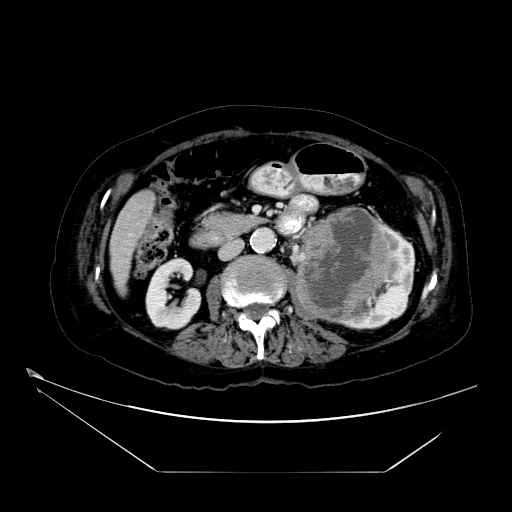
Picture 1: Axial slice of a contrast-enhanced CT, soft-tissue window.
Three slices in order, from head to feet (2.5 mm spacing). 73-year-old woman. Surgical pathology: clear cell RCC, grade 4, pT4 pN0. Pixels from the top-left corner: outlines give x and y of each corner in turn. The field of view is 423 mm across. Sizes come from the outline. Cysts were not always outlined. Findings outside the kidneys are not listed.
| Finding | Details | Position |
|---|---|---|
| Right kidney | 6.0 × 4.6 cm | <outline>180 258 190 263 191 278 186 281 181 276 172 277 170 283 179 287 167 288 172 297 168 303 177 300 179 304 187 288 194 288 200 293 200 305 182 327 159 327 153 325 147 313 146 292 154 272 160 265</outline> |
| Region outlined for the tumor in the left kidney | – | <outline>354 206 367 210 386 225 394 244 395 269 375 295 348 317 338 322 314 317 302 309 296 293 298 256 303 234 314 222 343 207</outline> |
| Left kidney | – | <outline>388 226 411 242 414 251 413 280 407 307 398 318 390 320 378 328 350 328 340 324 340 320 349 317 373 297 396 269 396 248 389 235</outline> |
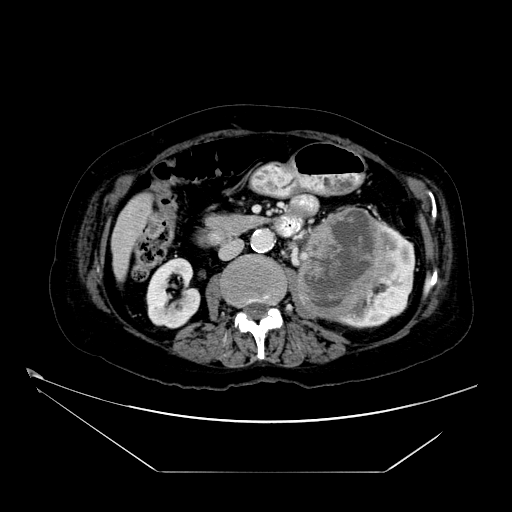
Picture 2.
| Finding | Details | Position |
|---|---|---|
| Right kidney | 5.9 × 4.6 cm | <outline>181 258 191 265 189 285 199 292 198 308 178 327 157 325 148 314 146 295 154 271 163 263</outline> |
| Region outlined for the tumor in the left kidney | – | <outline>353 206 368 211 372 217 384 223 394 266 387 280 380 283 349 315 338 320 318 317 303 309 297 293 302 246 312 228 328 214</outline> |
| Left kidney | – | <outline>384 223 399 232 413 245 415 263 407 306 398 315 378 326 359 328 340 322 340 319 366 300 380 283 387 280 393 269 392 250</outline> |
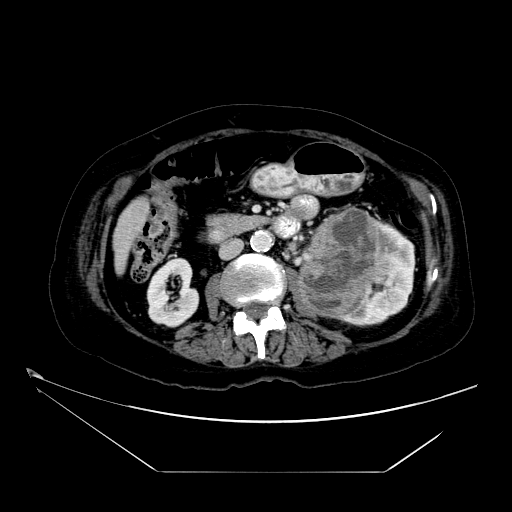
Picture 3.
| Finding | Details | Position |
|---|---|---|
| Right kidney | 5.8 cm in long axis | <outline>181 258 188 261 191 267 190 286 197 291 199 299 191 317 172 327 156 323 150 318 148 313 147 291 155 271 166 262</outline> |
| Region outlined for the tumor in the left kidney | – | <outline>353 206 368 212 380 223 387 246 388 269 348 313 339 319 330 318 305 308 299 299 298 282 302 255 314 230 324 218</outline> |
| Left kidney | – | <outline>380 222 395 228 414 246 412 290 406 307 382 322 362 326 350 324 340 319 362 300 373 283 380 280 389 269 388 247</outline> |